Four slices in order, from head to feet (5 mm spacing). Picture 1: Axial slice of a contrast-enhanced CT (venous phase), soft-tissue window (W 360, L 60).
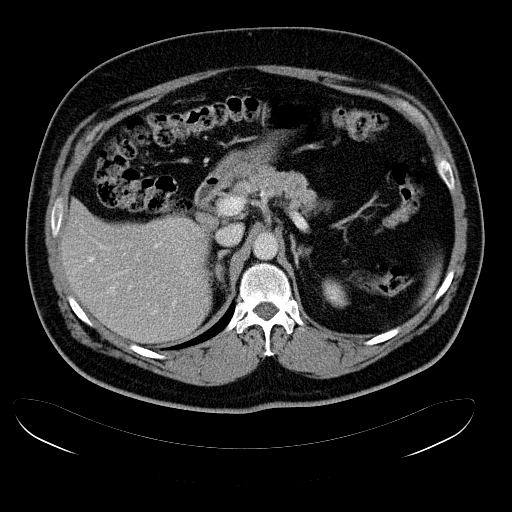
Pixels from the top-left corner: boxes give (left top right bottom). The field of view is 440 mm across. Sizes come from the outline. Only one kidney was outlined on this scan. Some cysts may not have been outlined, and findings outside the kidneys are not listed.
- Left kidney: 3.0 × 1.9 cm; box (321 278 348 307)
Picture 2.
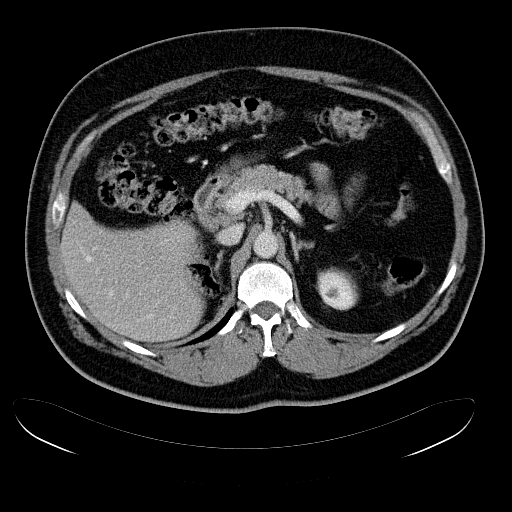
| Finding | Details | Position |
|---|---|---|
| Region outlined as a mass in the upper pole of the left kidney | – | box (326 288 338 297) |
| Left kidney | 4.2 × 3.2 cm | box (316 268 358 310) |
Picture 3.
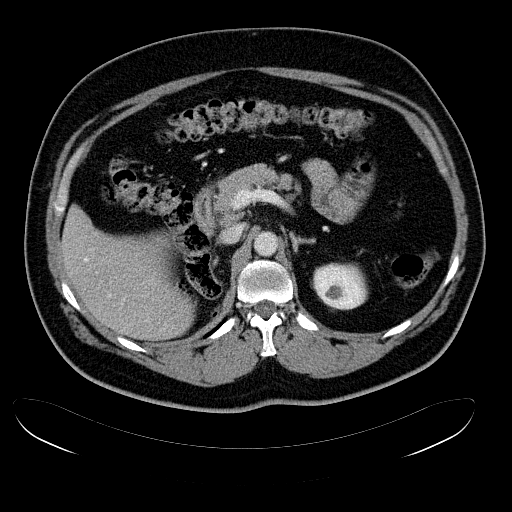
| Finding | Details | Position |
|---|---|---|
| Region outlined as a mass in the upper pole of the left kidney | – | box (325 285 342 299) |
| Left kidney | 5.2 × 4.3 cm | box (312 263 367 310) |
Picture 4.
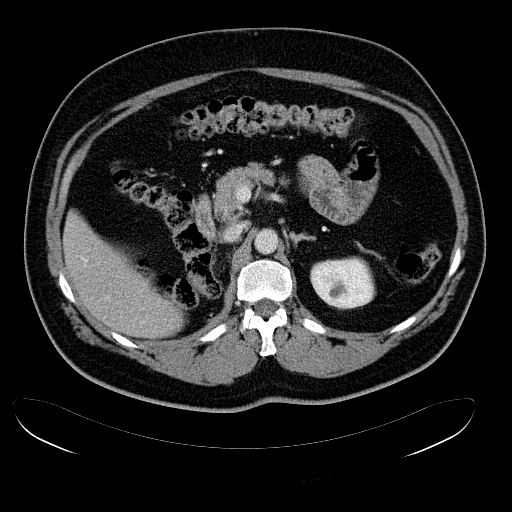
| Finding | Details | Position |
|---|---|---|
| Region outlined as a mass in the upper pole of the left kidney | – | box (329 286 342 298) |
| Left kidney | 6.0 cm in long axis, averaging 165 HU | box (310 257 375 309) |